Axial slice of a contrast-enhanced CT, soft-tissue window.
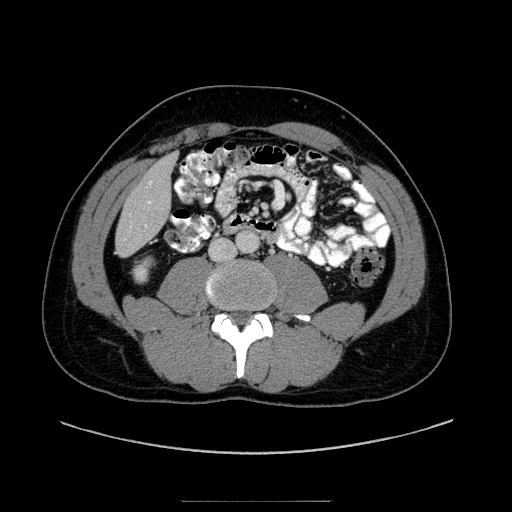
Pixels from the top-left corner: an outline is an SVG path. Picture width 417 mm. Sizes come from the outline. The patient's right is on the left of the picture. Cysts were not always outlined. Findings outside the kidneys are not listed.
- Right kidney: 27 × 17 mm; outline M147 255L152 256L155 260V264L151 269L148 280L144 284H136L130 272L134 262Z